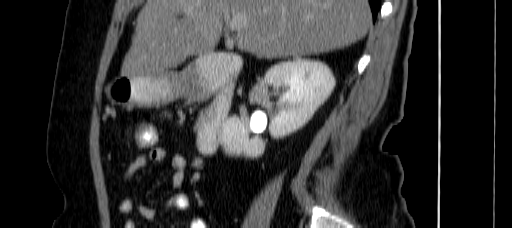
TECHNIQUE: Sagittal reformat of a contrast-enhanced CT (delayed phase), soft-tissue window.
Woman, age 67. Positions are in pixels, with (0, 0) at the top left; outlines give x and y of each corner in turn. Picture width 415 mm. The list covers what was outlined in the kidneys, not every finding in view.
FINDINGS: The picture shows the right kidney, <outline>288 59 317 59 328 65 335 85 302 128 281 138 273 138 268 132 262 133 266 143 260 156 232 156 225 153 219 140 222 124 232 114 245 109 250 113 257 107 250 103 249 92 257 77 263 76 271 65</outline>.